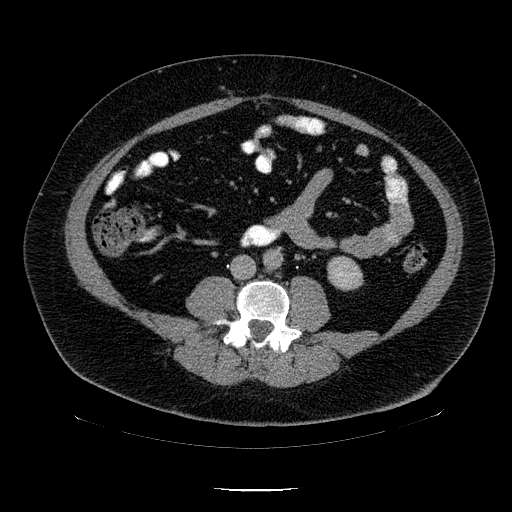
Picture 1: Contrast-enhanced CT, axial slice, soft-tissue window.
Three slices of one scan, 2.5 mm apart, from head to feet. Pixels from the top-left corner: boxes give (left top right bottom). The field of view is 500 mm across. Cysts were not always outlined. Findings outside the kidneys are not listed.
- Left kidney: 4.2 × 3.3 cm; box (327 256 363 291)
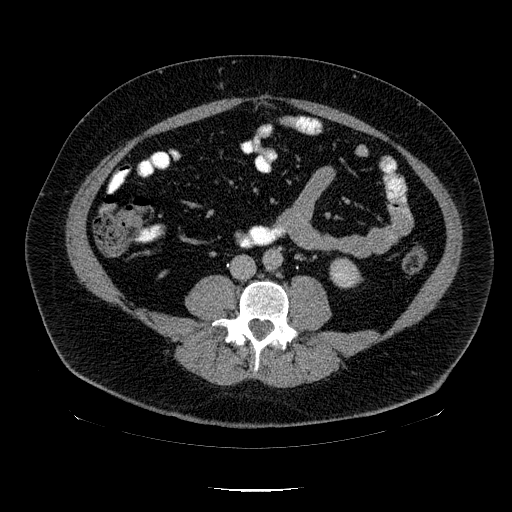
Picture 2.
- Left kidney: 3.5 × 2.9 cm; box (329 257 362 288)
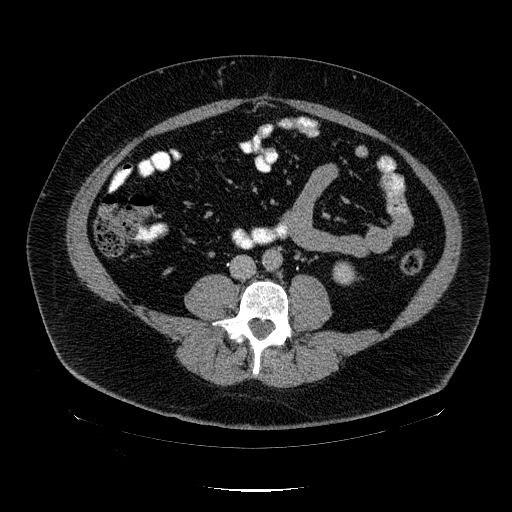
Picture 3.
- Left kidney: 2.8 × 2.3 cm; box (332 260 358 285)